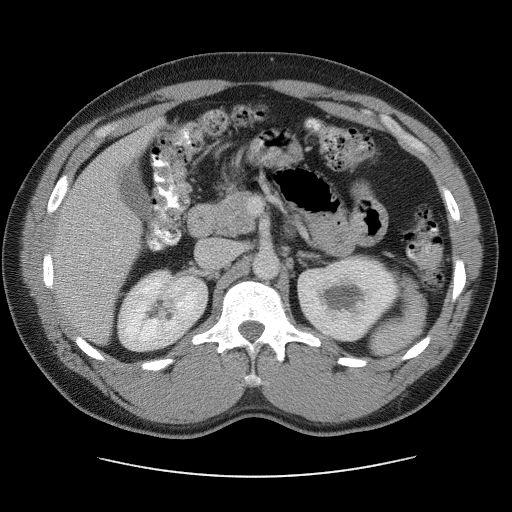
Picture 1: Axial slice of a contrast-enhanced CT, soft-tissue window.
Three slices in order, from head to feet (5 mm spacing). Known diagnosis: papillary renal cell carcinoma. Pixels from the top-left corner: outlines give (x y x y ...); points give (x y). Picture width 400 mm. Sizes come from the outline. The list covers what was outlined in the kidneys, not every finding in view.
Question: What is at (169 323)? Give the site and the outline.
Answer: Right kidney, 7.8 cm in long axis; outline (165 268 173 274 187 269 198 272 206 285 206 303 202 314 179 339 163 347 145 350 126 342 118 326 118 315 124 297 140 277).
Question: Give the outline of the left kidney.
Answer: Outline (349 255 372 257 392 273 396 283 396 292 394 299 368 329 356 338 340 340 311 324 302 312 297 285 301 271), 7.8 cm in long axis.
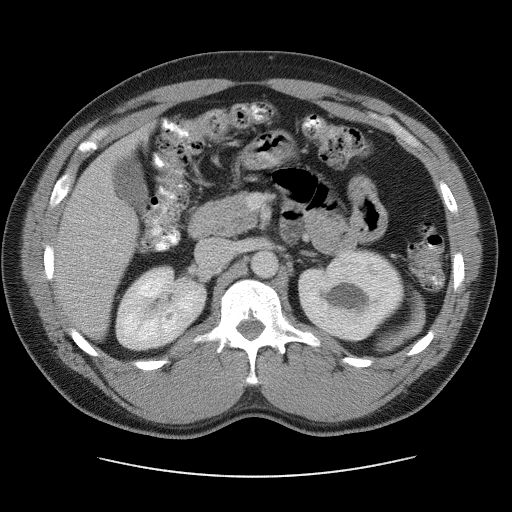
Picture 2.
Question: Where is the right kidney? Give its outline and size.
Answer: Outline (168 265 176 275 186 272 204 282 206 294 201 312 173 340 157 347 137 348 126 345 118 336 116 318 120 301 133 280 146 270), 7.9 × 5.7 cm.
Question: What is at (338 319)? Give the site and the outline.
Answer: Left kidney, 8.2 × 7.2 cm; outline (343 249 367 250 383 255 396 269 402 285 396 309 368 335 354 340 334 336 312 323 301 307 298 288 302 270 326 263).
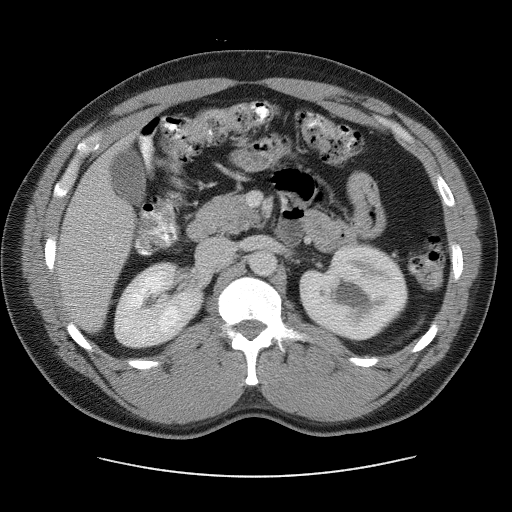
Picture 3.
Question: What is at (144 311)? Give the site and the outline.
Answer: Right kidney, 7.9 cm in long axis; outline (160 261 169 261 185 269 201 283 203 299 199 309 172 338 154 345 133 347 124 344 116 336 114 318 118 300 133 277 144 268).
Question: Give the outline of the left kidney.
Answer: Outline (354 243 369 244 390 255 396 261 406 287 405 297 396 314 372 334 359 339 339 335 316 323 304 309 300 294 300 278 303 271 314 267 316 263 321 263 326 267 333 252 344 245), 8.4 cm in long axis.